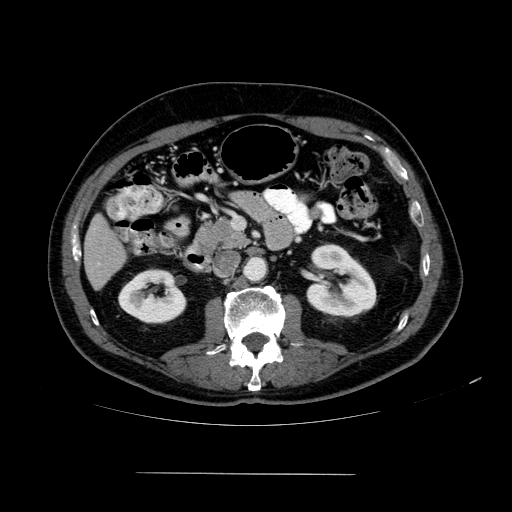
Picture 1: Contrast-enhanced CT, axial slice, soft-tissue window (W 400, L 90).
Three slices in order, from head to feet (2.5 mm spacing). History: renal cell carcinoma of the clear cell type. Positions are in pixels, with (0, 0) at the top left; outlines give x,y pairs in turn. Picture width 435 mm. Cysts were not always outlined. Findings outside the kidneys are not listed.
- Right kidney: 58 × 47 mm; outline (161,269,173,275,184,295,185,305,183,312,171,320,149,323,125,312,118,303,119,292,140,272)
- Left kidney: 69 × 54 mm; outline (338,245,365,268,375,289,375,301,371,308,345,316,322,312,309,303,306,294,318,272,312,259,316,247)
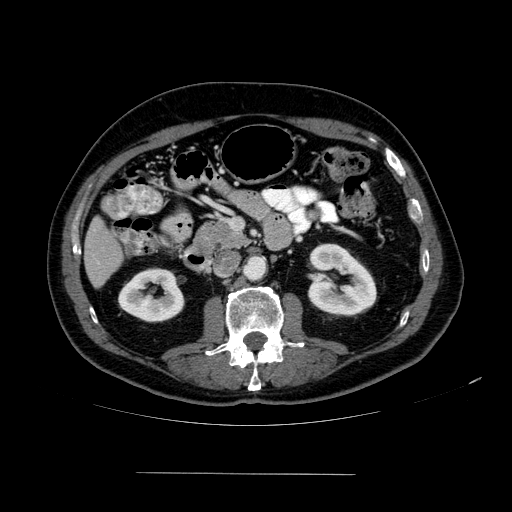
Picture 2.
- Right kidney: 58 × 46 mm; outline (149,268,168,270,175,276,184,298,182,311,160,321,141,320,125,312,117,299,120,290,133,275)
- Left kidney: 69 × 53 mm; outline (339,245,371,275,376,290,372,305,361,312,346,315,326,312,313,304,308,291,317,271,310,258,316,246)
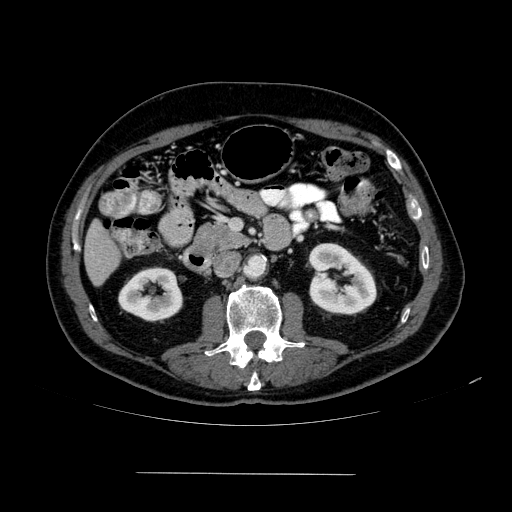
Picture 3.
- Right kidney: 56 × 45 mm; outline (166,268,176,277,182,304,178,312,167,318,144,320,121,308,117,299,119,291,141,270)
- Left kidney: 69 mm in long axis; outline (326,243,339,245,368,269,376,290,372,304,358,312,343,313,328,311,313,302,310,286,315,270,309,257,317,245)